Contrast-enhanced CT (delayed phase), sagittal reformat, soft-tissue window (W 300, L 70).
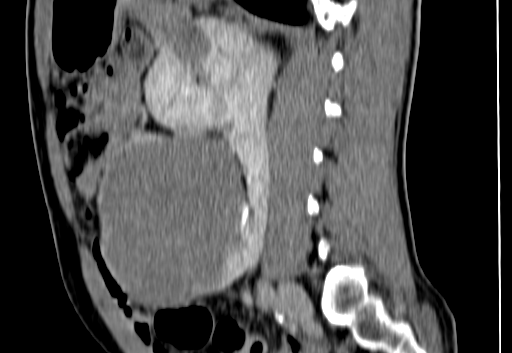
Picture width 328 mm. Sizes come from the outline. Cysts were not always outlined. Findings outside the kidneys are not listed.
Left renal mass (part 1 of 3): 122 mm in long axis. A left renal mass (part 2 of 3) is seen (36 × 30 mm). The picture shows a left renal mass (part 3 of 3), 26 × 11 mm. The left kidney is seen.
Pathology of the left renal mass: papillary RCC.